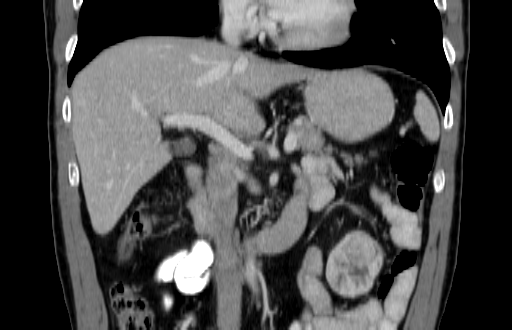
Contrast-enhanced CT, coronal reformat, soft-tissue window.
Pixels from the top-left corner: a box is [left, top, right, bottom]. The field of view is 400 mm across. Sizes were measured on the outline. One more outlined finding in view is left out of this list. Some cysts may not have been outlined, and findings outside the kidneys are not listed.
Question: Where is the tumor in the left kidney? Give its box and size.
Answer: Box [325, 231, 384, 297], 55 × 42 mm.
The tumor in the left kidney proved to be renal cell carcinoma of the clear cell type.